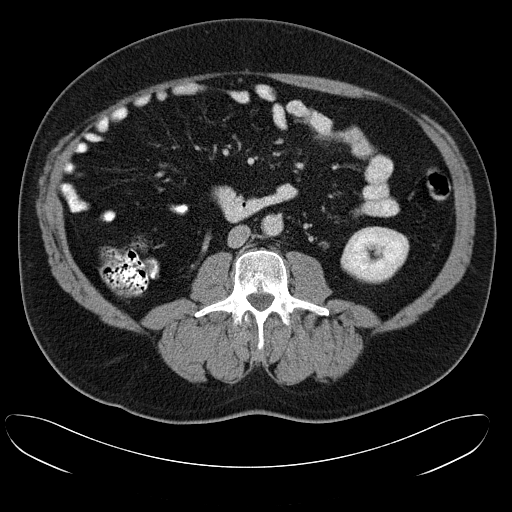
Picture 1: Venous-phase CT, axial slice, soft-tissue window.
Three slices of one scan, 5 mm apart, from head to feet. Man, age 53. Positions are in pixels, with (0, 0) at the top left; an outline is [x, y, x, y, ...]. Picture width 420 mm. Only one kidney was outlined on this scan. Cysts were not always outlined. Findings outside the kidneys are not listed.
FINDINGS: The picture shows the left kidney, 59 × 46 mm; outline [376, 226, 402, 233, 408, 240, 409, 249, 403, 263, 387, 280, 360, 281, 342, 268, 340, 260, 347, 241, 358, 230].
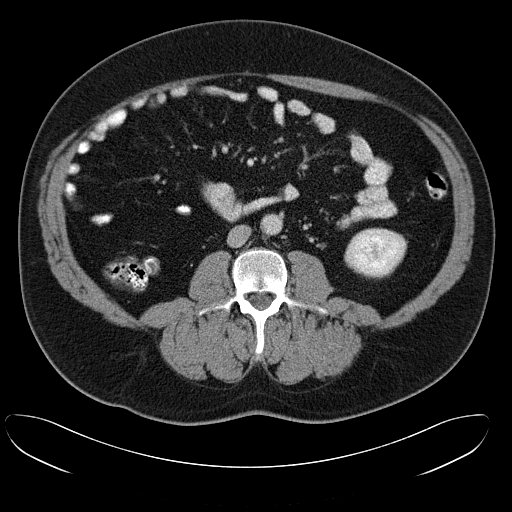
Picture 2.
FINDINGS: Left kidney: 54 × 42 mm; outline [361, 230, 391, 230, 406, 240, 402, 260, 389, 275, 379, 278, 367, 277, 347, 266, 344, 259, 347, 245].
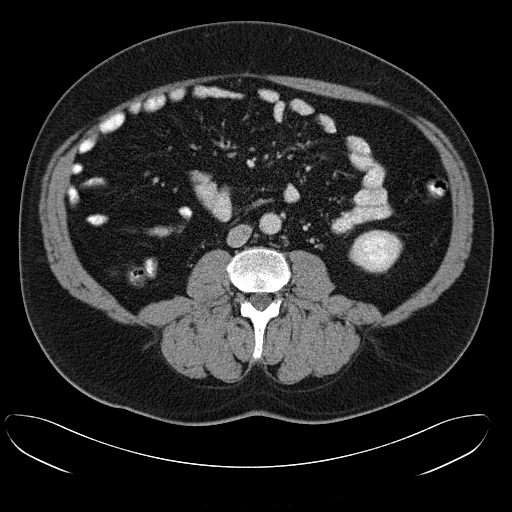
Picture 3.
FINDINGS: The left kidney is seen (46 × 36 mm); outline [369, 230, 385, 230, 395, 234, 402, 245, 398, 258, 386, 271, 373, 272, 364, 270, 350, 261, 348, 256, 354, 240, 358, 235].